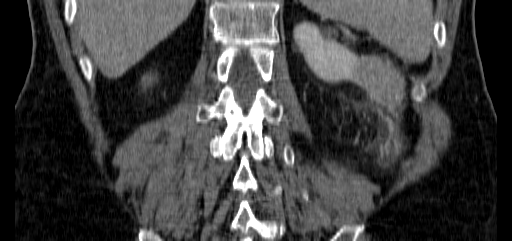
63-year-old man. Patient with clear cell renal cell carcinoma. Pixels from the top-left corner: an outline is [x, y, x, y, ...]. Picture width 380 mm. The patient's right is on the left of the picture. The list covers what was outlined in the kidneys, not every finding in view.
FINDINGS:
1. The picture shows the right kidney, 1.8 × 1.1 cm; outline [151, 71, 158, 73, 157, 82, 147, 90, 142, 90, 140, 83, 141, 77].
2. The left kidney is seen; outline [306, 20, 316, 24, 322, 39, 338, 41, 358, 54, 350, 69, 350, 80, 329, 84, 314, 76, 307, 68, 298, 44, 293, 40, 293, 28, 297, 22].
3. Edge of the tumor in the left kidney (part 1 of 2): 5.2 cm in long axis; outline [359, 55, 387, 55, 399, 67, 405, 82, 406, 98, 403, 108, 396, 112, 386, 110, 352, 82, 351, 69].
4. Edge of the tumor in the left kidney (part 2 of 2): 1.7 cm in long axis; outline [395, 136, 402, 136, 404, 138, 406, 147, 400, 155, 394, 157, 390, 149, 391, 140].
Contrast-enhanced CT (delayed phase), coronal reformat, soft-tissue window (W 450, L 110).